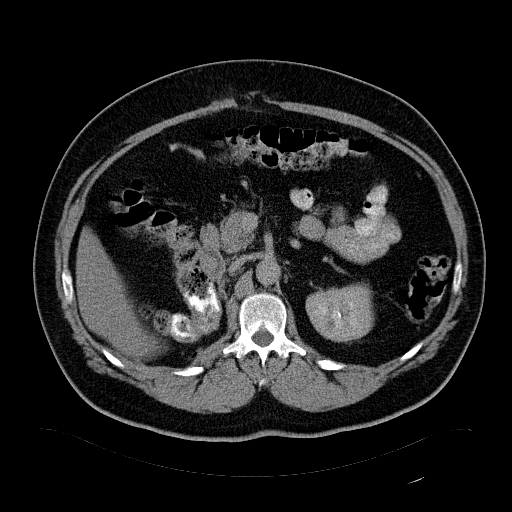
Picture 1: Delayed-phase CT, axial slice, soft-tissue window (W 360, L 60).
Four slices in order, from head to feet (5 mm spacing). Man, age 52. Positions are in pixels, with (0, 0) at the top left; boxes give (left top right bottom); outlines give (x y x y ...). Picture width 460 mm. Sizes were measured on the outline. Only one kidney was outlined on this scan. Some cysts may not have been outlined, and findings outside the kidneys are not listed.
FINDINGS:
1. The region outlined as a mass in the upper pole of the left kidney is seen; box (328 321 333 326).
2. Left kidney: 65 × 57 mm, mean 80 HU; outline (366 284 371 291 374 319 371 330 350 341 332 341 320 335 306 312 307 296 332 287).
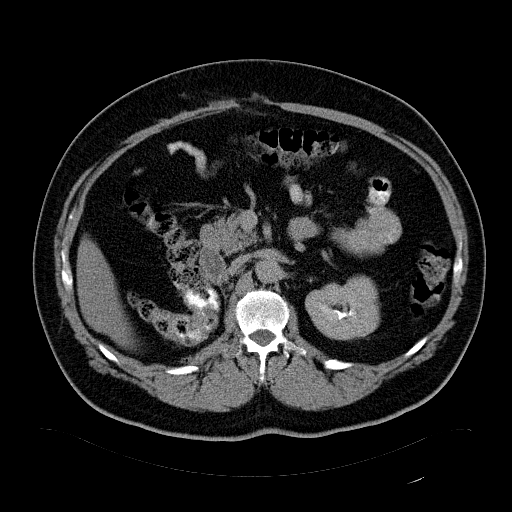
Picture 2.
FINDINGS: Left kidney: 70 × 62 mm, mean 85 HU; outline (353 276 370 278 375 284 380 319 376 329 364 336 347 340 322 334 306 310 306 295 330 283 343 285).
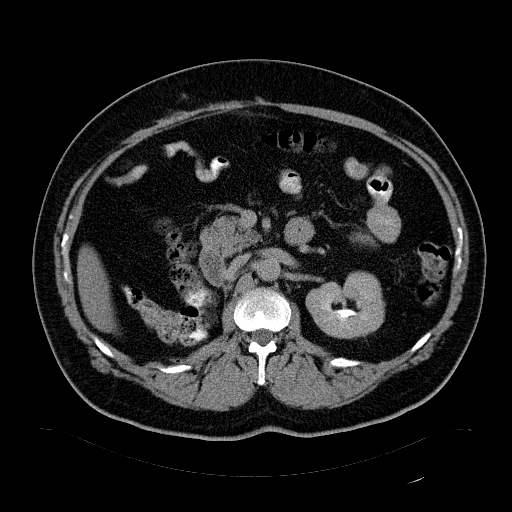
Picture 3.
FINDINGS: The left kidney is seen (73 mm in long axis, averaging 95 HU); outline (356 271 375 276 379 282 384 303 384 317 376 330 366 335 340 338 326 334 316 325 306 306 306 296 311 289 331 281 342 286 347 276).
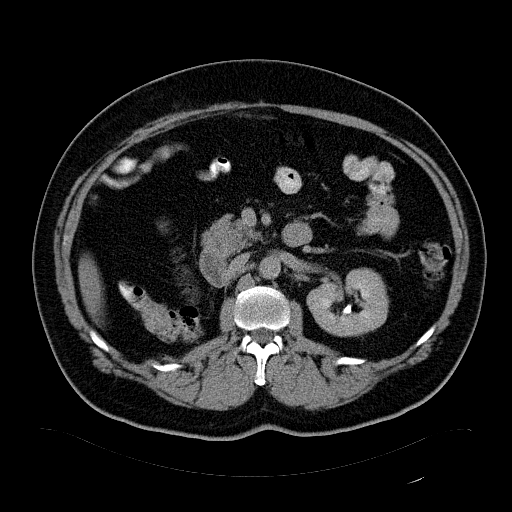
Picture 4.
FINDINGS: The left kidney is seen (75 mm in long axis, about 90 HU); outline (368 268 376 272 385 285 388 300 386 319 382 325 361 335 342 336 324 330 316 323 306 303 306 296 310 290 326 281 339 280 344 286 347 274 355 269).